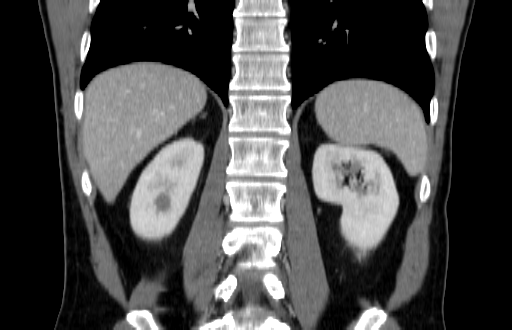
Coronal reformat of a contrast-enhanced CT, soft-tissue window (W 400, L 90).
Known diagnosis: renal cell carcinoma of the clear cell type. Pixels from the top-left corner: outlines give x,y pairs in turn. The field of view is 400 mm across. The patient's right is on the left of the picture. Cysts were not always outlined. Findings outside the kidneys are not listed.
- Right kidney: 90 mm in long axis, about 190 HU; outline (180,138,200,141,204,146,204,162,179,223,173,233,158,242,145,242,133,232,129,216,131,195,142,170,157,151,171,141)
- Left kidney: 95 mm in long axis; outline (321,144,366,147,377,151,393,176,399,200,396,216,382,242,362,258,354,255,338,230,340,205,322,201,315,194,311,170,315,151)